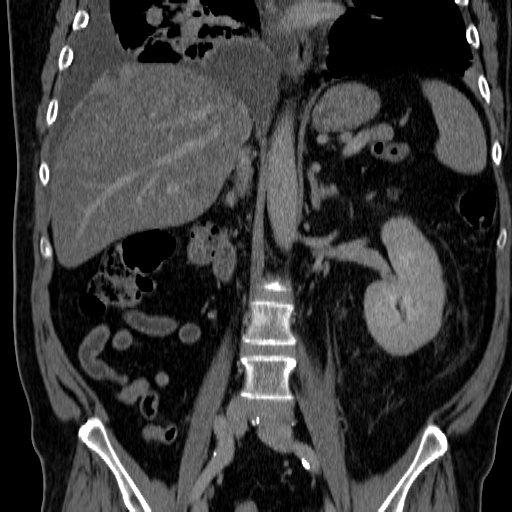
Coronal reformat of a venous-phase CT, soft-tissue window.
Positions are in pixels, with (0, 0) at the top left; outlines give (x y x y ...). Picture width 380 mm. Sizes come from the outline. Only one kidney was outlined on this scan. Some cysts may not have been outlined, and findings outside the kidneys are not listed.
- Left kidney: 104 × 59 mm; outline (399 216 410 218 434 248 445 284 442 325 434 338 406 355 391 355 380 347 368 330 364 313 368 286 380 279 385 273 385 262 392 268 382 240 382 227 390 218)